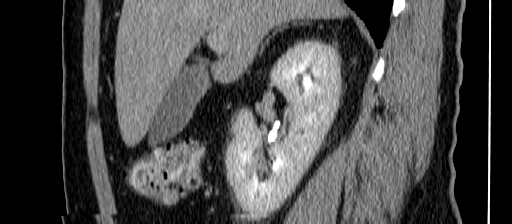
TECHNIQUE: Contrast-enhanced CT (delayed phase), sagittal reformat, soft-tissue window (W 360, L 60).
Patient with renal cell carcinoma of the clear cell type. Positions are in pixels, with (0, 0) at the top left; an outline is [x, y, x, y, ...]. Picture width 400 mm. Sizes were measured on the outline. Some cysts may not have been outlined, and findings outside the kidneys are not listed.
FINDINGS: The picture shows the right kidney, 149 × 72 mm; outline [319, 38, 337, 48, 341, 58, 342, 92, 334, 120, 320, 149, 290, 197, 273, 213, 245, 213, 237, 203, 226, 174, 225, 155, 231, 122, 236, 112, 246, 106, 252, 111, 257, 123, 260, 123, 262, 119, 255, 110, 255, 103, 261, 101, 269, 89, 270, 71, 277, 58, 296, 42].